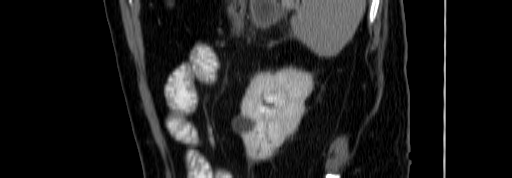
Sagittal reformat of a contrast-enhanced CT, soft-tissue window.
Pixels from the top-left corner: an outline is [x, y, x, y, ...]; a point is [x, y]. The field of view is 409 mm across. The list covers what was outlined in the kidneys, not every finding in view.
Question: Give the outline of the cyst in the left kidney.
Answer: Outline [236, 116, 247, 116, 253, 119, 255, 124, 252, 130, 246, 133, 239, 133, 233, 127, 233, 119], 19 × 14 mm.
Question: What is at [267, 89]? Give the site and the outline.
Answer: Left kidney, 86 mm in long axis; outline [286, 66, 294, 66, 311, 72, 314, 75, 314, 86, 305, 100, 306, 111, 297, 131, 287, 138, 278, 152, 264, 161, 251, 161, 246, 155, 240, 135, 253, 130, 256, 122, 248, 115, 240, 114, 240, 104, 253, 75, 266, 69, 282, 69].